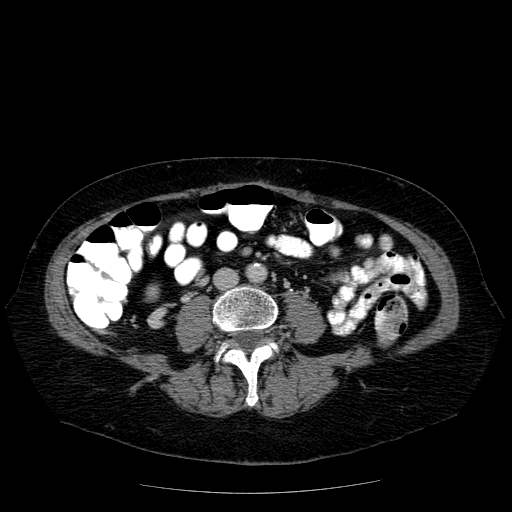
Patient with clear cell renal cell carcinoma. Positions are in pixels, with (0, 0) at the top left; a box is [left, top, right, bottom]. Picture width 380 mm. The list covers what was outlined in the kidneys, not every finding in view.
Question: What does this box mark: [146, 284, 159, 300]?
Answer: Right kidney, 14 mm in long axis.
Delayed-phase CT, axial slice, soft-tissue window (W 400, L 90).